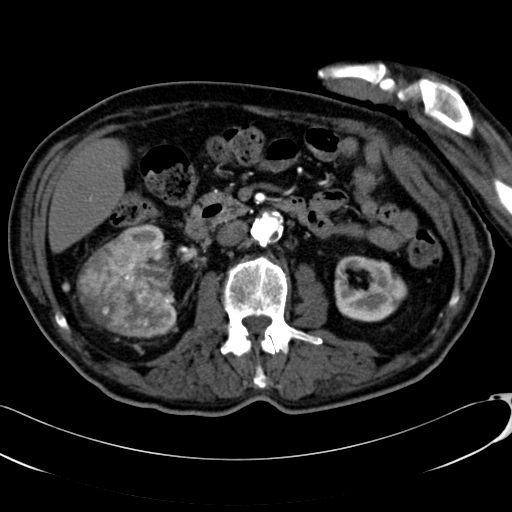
Picture 1: Axial slice of an arterial-phase CT, soft-tissue window (W 450, L 110).
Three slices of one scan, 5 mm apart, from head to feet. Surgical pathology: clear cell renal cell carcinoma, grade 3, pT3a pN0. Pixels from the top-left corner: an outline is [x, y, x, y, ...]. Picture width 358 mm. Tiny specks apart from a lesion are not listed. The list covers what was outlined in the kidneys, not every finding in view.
The picture shows a right renal mass, 78 × 72 mm, about 95 HU; outline [117, 237, 150, 243, 155, 247, 166, 249, 173, 268, 170, 286, 173, 293, 173, 323, 167, 333, 148, 338, 128, 337, 114, 333, 90, 320, 80, 303, 77, 280, 92, 251]. The picture shows the right kidney (part 1 of 2), about 130 HU; outline [147, 223, 159, 226, 165, 240, 170, 244, 166, 249, 155, 247, 150, 242, 118, 236, 125, 228]. The picture shows the right kidney (part 2 of 2), outline [174, 298, 174, 306, 176, 312, 176, 319, 175, 324, 173, 325, 174, 320, 172, 303]. The left kidney is seen (54 mm in long axis); outline [358, 255, 386, 262, 407, 286, 407, 295, 393, 313, 382, 320, 368, 322, 349, 318, 340, 313, 335, 296, 335, 271, 341, 258].
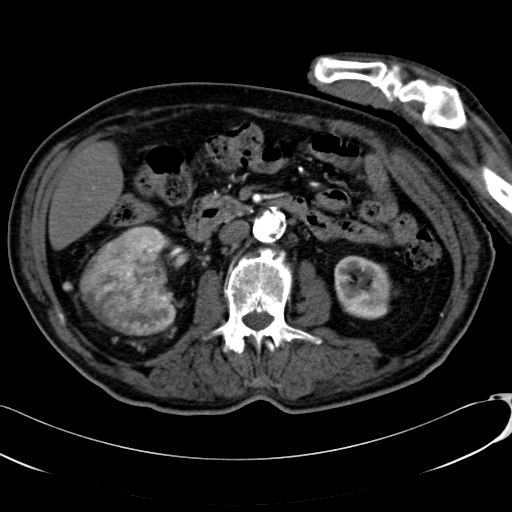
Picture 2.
Right renal mass: 73 mm in long axis, mean 105 HU; outline [113, 240, 136, 242, 153, 251, 163, 262, 166, 270, 165, 285, 170, 296, 167, 301, 170, 311, 167, 324, 163, 330, 150, 335, 127, 335, 101, 323, 81, 298, 79, 281, 91, 257, 105, 243]. Right kidney (part 1 of 2): outline [131, 227, 156, 227, 177, 247, 178, 266, 175, 268, 165, 265, 156, 254, 136, 242, 113, 239]. The right kidney (part 2 of 2) is seen; outline [169, 291, 172, 292, 173, 295, 175, 307, 175, 316, 172, 324, 163, 330, 168, 325, 167, 321, 168, 314, 170, 311, 169, 310, 170, 308, 169, 307, 168, 302, 169, 298, 171, 296, 170, 293, 169, 292]. The left kidney is seen (50 × 41 mm); outline [348, 255, 361, 256, 385, 267, 392, 283, 392, 293, 388, 301, 388, 311, 384, 315, 375, 319, 366, 319, 343, 310, 337, 297, 334, 276, 335, 266, 341, 258].
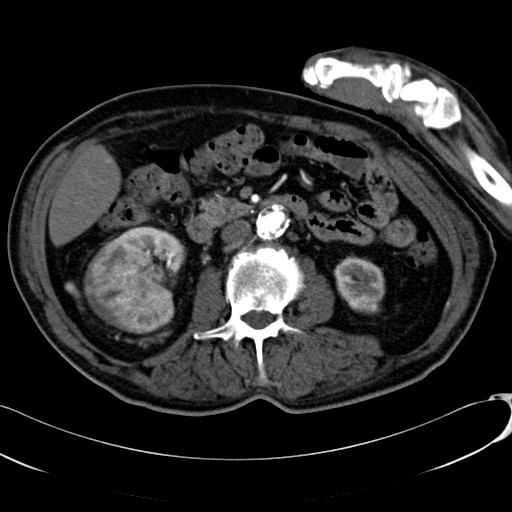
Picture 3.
Right renal mass: 70 × 56 mm, averaging 110 HU; outline [107, 242, 142, 250, 148, 256, 151, 264, 162, 272, 160, 283, 163, 287, 164, 305, 160, 324, 146, 333, 134, 333, 106, 323, 92, 309, 85, 295, 84, 281, 88, 266, 93, 257]. Right kidney: outline [138, 226, 152, 226, 171, 233, 180, 239, 186, 250, 185, 262, 171, 288, 174, 307, 172, 319, 156, 329, 161, 324, 165, 305, 164, 287, 161, 283, 161, 270, 151, 264, 148, 255, 142, 250, 125, 247, 109, 241]. The left kidney is seen (45 × 34 mm); outline [354, 256, 364, 258, 381, 269, 384, 279, 384, 293, 378, 312, 366, 313, 356, 311, 346, 304, 338, 292, 334, 270, 344, 258].